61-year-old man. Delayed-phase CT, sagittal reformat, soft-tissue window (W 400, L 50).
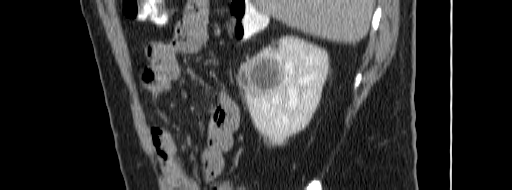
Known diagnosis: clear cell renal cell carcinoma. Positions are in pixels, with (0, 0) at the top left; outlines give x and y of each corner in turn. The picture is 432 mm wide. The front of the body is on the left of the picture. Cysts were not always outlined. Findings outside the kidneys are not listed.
Tumor in the middle part of the left kidney: 4.2 cm in long axis, mean 60 HU; <outline>253 56 265 56 281 63 284 68 284 76 282 83 269 94 254 97 245 94 237 85 236 75 241 63</outline>. The picture shows the left kidney, about 150 HU; <outline>282 36 298 36 326 50 329 60 329 70 319 103 307 127 290 137 285 144 268 144 253 124 244 93 259 98 270 94 282 83 285 69 281 63 266 55 256 54 268 45 272 49 276 49 278 39</outline>.